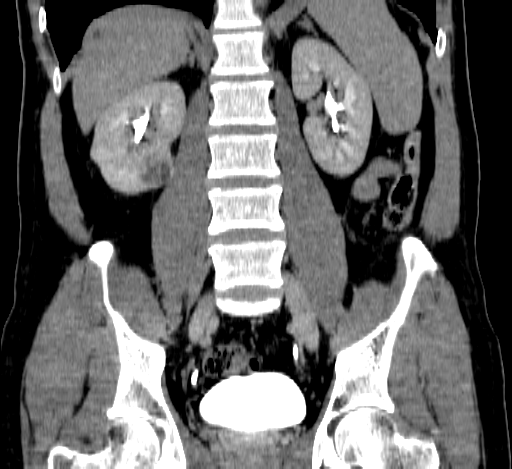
Coronal reformat of a delayed-phase CT, soft-tissue window (W 300, L 70).
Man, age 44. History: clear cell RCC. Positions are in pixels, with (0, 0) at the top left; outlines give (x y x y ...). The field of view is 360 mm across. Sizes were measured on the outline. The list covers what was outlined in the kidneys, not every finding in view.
- Right kidney: 88 × 58 mm, mean 135 HU; outline (158 78 169 78 178 82 185 98 186 112 181 130 173 143 170 155 166 152 153 152 147 148 136 153 134 170 147 190 137 194 123 194 107 184 91 158 96 121 102 111 132 89)
- Tumor in the lower pole of the right kidney: 30 × 27 mm, about 60 HU; outline (147 149 153 153 166 153 172 157 173 172 170 179 159 187 148 187 140 180 135 170 136 153 142 153)
- Left kidney: 104 mm in long axis; outline (303 36 315 36 335 47 365 79 370 92 372 115 364 159 354 173 346 177 338 177 322 169 311 154 304 137 303 121 308 107 295 97 291 80 293 46 296 40)